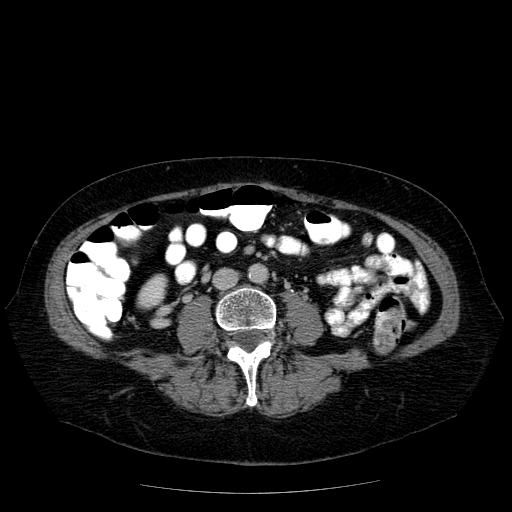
Axial slice of a contrast-enhanced CT (delayed phase), soft-tissue window.
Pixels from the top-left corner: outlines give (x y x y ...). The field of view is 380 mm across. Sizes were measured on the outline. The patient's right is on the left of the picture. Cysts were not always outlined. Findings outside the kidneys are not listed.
- Right kidney: 31 mm in long axis; outline (156 274 164 274 167 279 167 285 162 302 148 309 138 307 136 303 137 295 142 284)